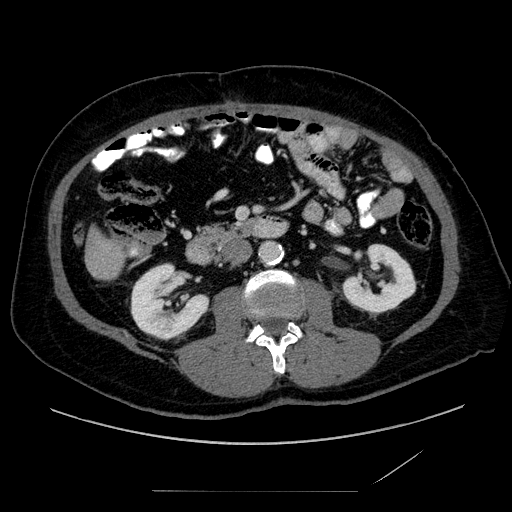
Picture 1: Contrast-enhanced CT, axial slice, soft-tissue window (W 400, L 90).
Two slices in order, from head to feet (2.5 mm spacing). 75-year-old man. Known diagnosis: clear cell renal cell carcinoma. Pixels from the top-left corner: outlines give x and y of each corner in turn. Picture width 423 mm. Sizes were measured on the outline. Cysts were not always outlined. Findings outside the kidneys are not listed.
Mass in the middle part of the right kidney: 2.0 cm in long axis, about 165 HU; <outline>161 315 164 315 171 318 173 322 171 332 168 337 164 338 159 338 156 337 153 332 152 328 153 320</outline>. Right kidney: <outline>168 262 172 263 186 281 173 293 188 291 191 296 201 293 208 296 209 302 207 310 189 329 170 339 162 339 168 337 173 330 172 318 161 314 153 320 152 332 158 338 144 332 133 319 131 296 134 283 145 271</outline>. The left kidney is seen (6.2 × 5.7 cm, about 170 HU); <outline>374 244 388 246 408 261 416 283 413 295 401 301 395 308 380 312 363 310 351 305 342 288 343 281 350 275 356 274 360 268 364 271 368 269 370 261 367 253 370 245</outline>.
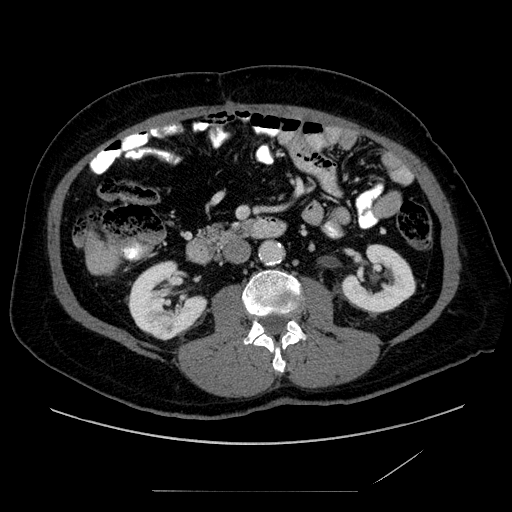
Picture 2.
Mass in the middle part of the right kidney: 2.2 cm in long axis, averaging 160 HU; <outline>164 313 171 316 174 321 174 328 172 335 166 339 160 339 154 337 150 328 151 320 157 315</outline>. Right kidney: <outline>163 261 176 262 182 272 183 282 176 287 177 290 191 287 187 292 189 296 201 295 207 302 201 316 189 329 169 339 175 328 172 316 163 312 151 320 149 328 153 336 136 325 128 304 133 282 143 271</outline>. The picture shows the left kidney, 6.1 × 5.6 cm, mean 170 HU; <outline>374 244 386 246 398 252 408 262 415 282 415 290 408 299 390 310 379 312 364 310 351 304 342 289 342 281 348 275 355 273 360 262 368 262 366 252 368 246</outline>.